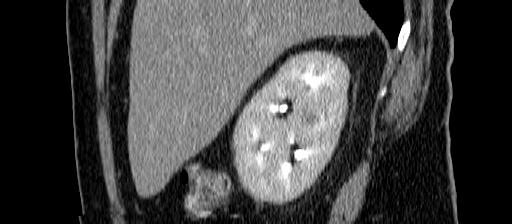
Delayed-phase CT, sagittal reformat, soft-tissue window.
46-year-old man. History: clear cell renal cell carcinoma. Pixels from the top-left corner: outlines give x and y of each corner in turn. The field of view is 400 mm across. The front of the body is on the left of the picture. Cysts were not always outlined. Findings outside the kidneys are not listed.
The right kidney is seen (13.1 × 7.9 cm); <outline>302 51 329 51 339 55 350 74 347 113 328 162 313 184 299 197 282 204 256 200 242 187 233 162 232 134 242 109 256 90 291 55</outline>. The picture shows the outer part of the right renal cyst, 1.6 cm in long axis; <outline>302 109 306 109 313 112 319 120 313 124 304 124 302 123 300 115</outline>.